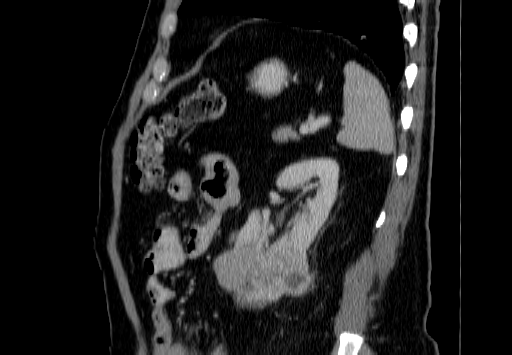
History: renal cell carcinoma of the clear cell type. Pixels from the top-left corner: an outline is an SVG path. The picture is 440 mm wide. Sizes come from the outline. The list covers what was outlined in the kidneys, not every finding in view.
FINDINGS:
1. The picture shows a mass in the left kidney, 87 × 56 mm; outline M237 231V244H262L266 246L270 244H291L304 251L312 280L307 293L302 296H281L277 301L263 307H240L233 296L218 283L213 269L214 259L219 253L233 246L230 243L231 233Z.
2. The left kidney is seen; outline M309 157H332L338 162V190L325 223L307 251L292 243H270L266 246L263 243H237L238 231L251 210L268 207L271 219L274 222L276 213L286 204H290L284 213L283 223L276 227L274 234L271 236L269 240L272 242L283 232L285 225L298 209L297 201L292 202L299 189L279 192L284 199L280 203L273 205L270 202L269 195L271 192L277 191L276 180L285 166Z.
Sagittal reformat of a contrast-enhanced CT (venous phase), soft-tissue window.